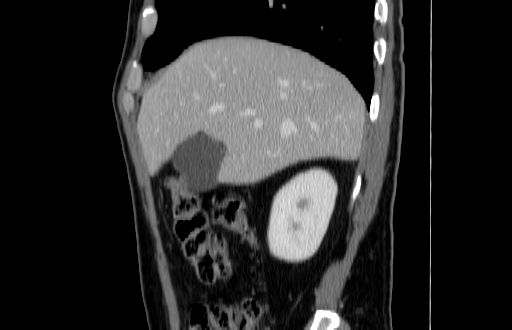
Contrast-enhanced CT, sagittal reformat, soft-tissue window.
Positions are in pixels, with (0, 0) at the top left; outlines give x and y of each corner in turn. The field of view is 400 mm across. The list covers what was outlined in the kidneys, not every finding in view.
- Right kidney: 80 × 48 mm; <outline>310 167 323 167 337 183 337 193 320 245 310 258 302 262 287 262 276 258 270 252 267 241 267 228 274 196 284 183</outline>